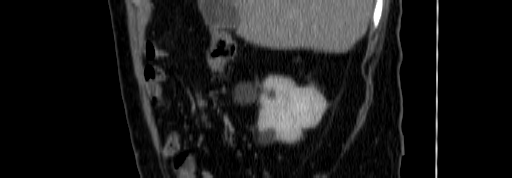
Contrast-enhanced CT, sagittal reformat, soft-tissue window (W 450, L 110).
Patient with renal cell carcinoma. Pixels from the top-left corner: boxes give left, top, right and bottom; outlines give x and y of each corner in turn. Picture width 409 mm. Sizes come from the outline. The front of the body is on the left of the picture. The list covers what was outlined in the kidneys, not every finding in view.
Outer part of the cyst in the middle part of the right kidney (part 1 of 2): 2.3 cm in long axis; <outline>247 82 250 82 252 84 257 82 258 85 256 88 256 95 253 102 245 102 242 105 236 102 234 92 237 85 239 84 246 84</outline>. The outer part of the cyst in the middle part of the right kidney (part 2 of 2) is seen (1.0 × 0.6 cm); <box>268 88 275 99</box>. The picture shows the edge of the cyst in the lower pole of the right kidney, 1.7 × 1.2 cm; <outline>267 128 274 128 275 135 272 142 258 142 259 132</outline>. Right kidney: 6.1 × 6.0 cm, averaging 155 HU; <outline>268 75 287 75 298 84 312 81 327 100 326 111 319 124 305 131 297 143 278 142 273 127 258 132 258 82</outline>.